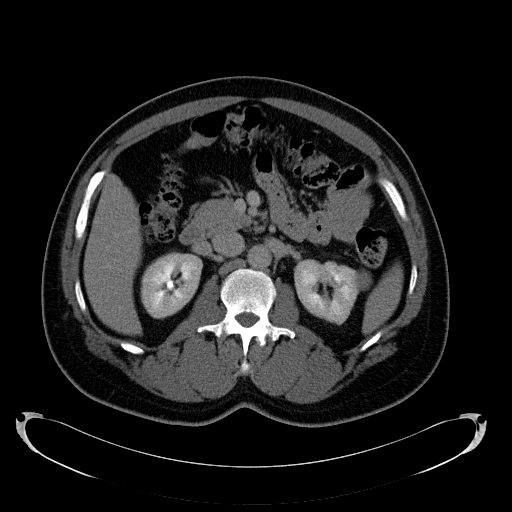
Picture 1: Axial slice of a contrast-enhanced CT, soft-tissue window.
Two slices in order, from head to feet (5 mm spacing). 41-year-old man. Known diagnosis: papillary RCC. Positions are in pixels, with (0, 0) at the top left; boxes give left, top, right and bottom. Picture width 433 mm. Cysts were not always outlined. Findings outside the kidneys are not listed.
- Right kidney: 6.5 × 4.8 cm; <box>140 252 202 318</box>
- Left kidney: 6.5 × 5.4 cm; <box>294 259 359 325</box>
- Left renal mass: 1.9 × 1.8 cm; <box>352 269 372 290</box>
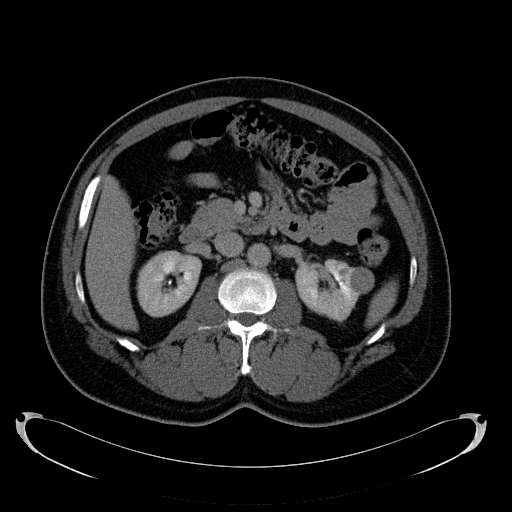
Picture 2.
- Right kidney: 6.6 cm in long axis; <box>136 250 201 317</box>
- Left kidney: 6.2 × 5.3 cm; <box>294 258 360 322</box>
- Left renal mass: 2.4 cm in long axis; <box>349 267 374 293</box>